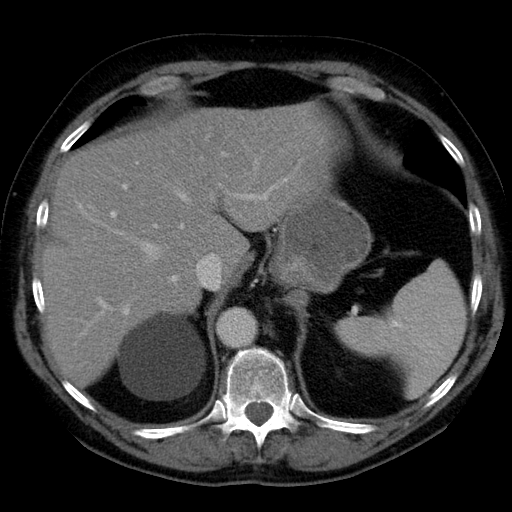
Picture 1: Venous-phase CT, axial slice, soft-tissue window.
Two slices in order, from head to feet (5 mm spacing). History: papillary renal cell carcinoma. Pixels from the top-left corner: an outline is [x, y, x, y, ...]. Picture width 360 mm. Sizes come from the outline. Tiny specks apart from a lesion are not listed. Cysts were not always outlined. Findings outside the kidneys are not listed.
[{"finding": "cyst in the right kidney", "details": "65 mm in long axis", "outline": "[156, 315, 182, 316, 191, 324, 204, 349, 205, 363, 201, 378, 187, 394, 172, 399, 149, 399, 136, 395, 124, 383, 117, 362, 119, 347, 124, 337, 135, 326]"}]
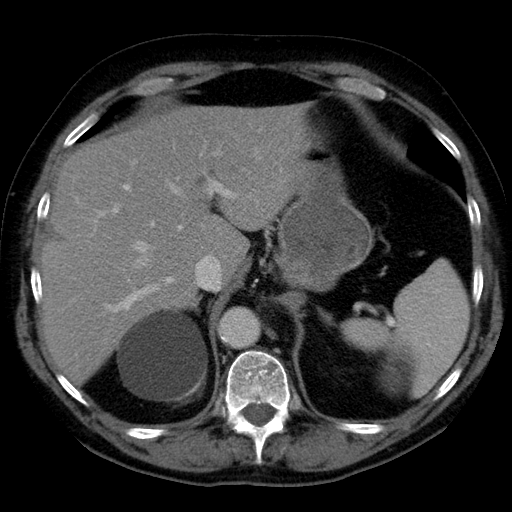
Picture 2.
[{"finding": "cyst in the right kidney", "details": "67 × 62 mm", "outline": "[166, 310, 181, 312, 195, 323, 207, 356, 202, 380, 185, 395, 168, 401, 134, 394, 124, 385, 117, 362, 119, 343, 130, 327, 155, 312]"}, {"finding": "right kidney", "outline": "[204, 376, 202, 386, 196, 394, 179, 402, 170, 401, 179, 398, 188, 393]"}, {"finding": "edge of the tumor in the left kidney", "details": "33 × 24 mm", "outline": "[389, 351, 407, 353, 412, 359, 414, 367, 414, 372, 409, 388, 402, 393, 392, 395, 386, 394, 378, 377, 383, 368, 382, 365, 385, 354]"}]